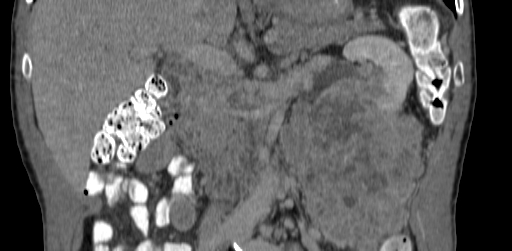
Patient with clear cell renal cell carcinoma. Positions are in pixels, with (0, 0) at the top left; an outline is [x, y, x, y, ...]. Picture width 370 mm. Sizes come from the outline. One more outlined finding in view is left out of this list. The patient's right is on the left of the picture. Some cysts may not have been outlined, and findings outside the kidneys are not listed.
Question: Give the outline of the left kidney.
Answer: Outline [380, 35, 398, 43, 407, 54, 413, 68, 412, 80, 403, 104, 390, 105, 385, 98, 383, 81, 378, 76, 340, 79, 328, 64, 321, 63, 319, 59, 322, 57, 340, 58, 342, 47, 357, 36].
Contrast-enhanced CT (delayed phase), coronal reformat, soft-tissue window (W 450, L 110).